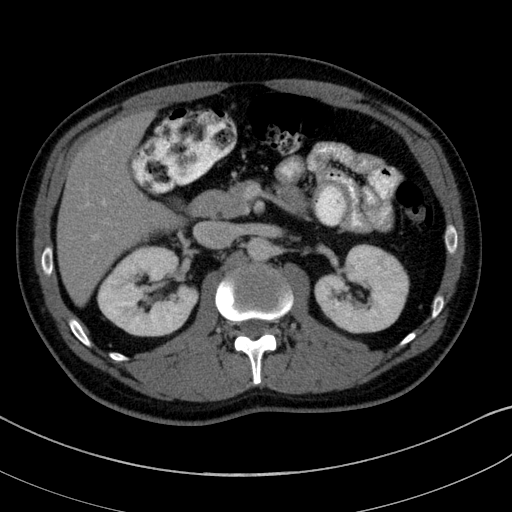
Axial slice of a venous-phase CT, soft-tissue window (W 450, L 110), mean of 3 thin slices.
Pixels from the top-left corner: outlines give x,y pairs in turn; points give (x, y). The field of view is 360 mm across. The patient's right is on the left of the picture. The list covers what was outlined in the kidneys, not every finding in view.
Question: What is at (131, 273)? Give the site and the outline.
Answer: Right kidney, 71 mm in long axis; outline (148,245,163,246,174,251,179,261,178,270,183,283,194,288,197,293,196,302,186,322,172,333,161,336,129,334,104,317,97,303,98,289,103,279,116,263,136,248).
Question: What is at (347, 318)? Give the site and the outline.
Answer: Left kidney, 67 × 63 mm, mean 165 HU; outline (359,244,377,246,394,255,409,279,409,287,403,307,394,323,379,331,354,333,342,329,324,315,316,299,315,287,320,277,342,267,351,248).